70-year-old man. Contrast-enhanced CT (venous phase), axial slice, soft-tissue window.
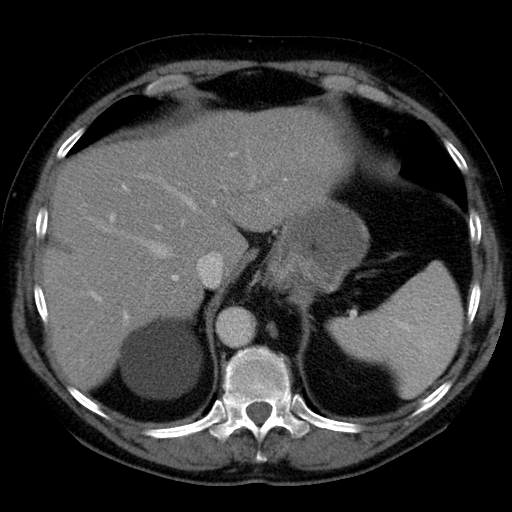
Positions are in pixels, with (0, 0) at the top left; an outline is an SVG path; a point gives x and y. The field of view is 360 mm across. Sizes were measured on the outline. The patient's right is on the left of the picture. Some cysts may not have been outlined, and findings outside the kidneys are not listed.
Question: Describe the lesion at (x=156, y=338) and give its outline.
Answer: Right renal cyst, 62 × 58 mm; outline M173 318L186 321L202 354L195 384L180 396L171 398H153L135 393L125 383L118 364L120 348L125 338L132 331L155 320Z.